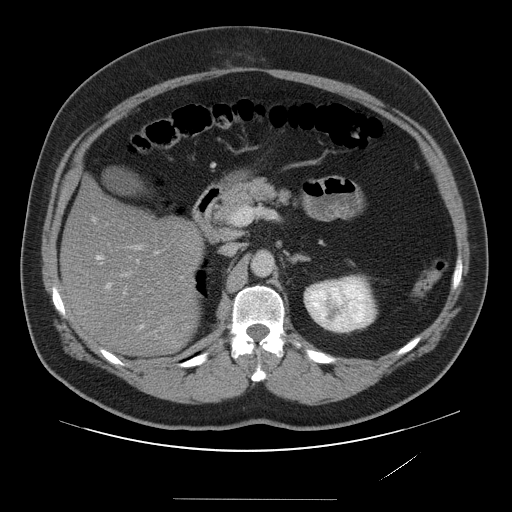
Picture 1: Axial slice of a contrast-enhanced CT, soft-tissue window (W 400, L 40).
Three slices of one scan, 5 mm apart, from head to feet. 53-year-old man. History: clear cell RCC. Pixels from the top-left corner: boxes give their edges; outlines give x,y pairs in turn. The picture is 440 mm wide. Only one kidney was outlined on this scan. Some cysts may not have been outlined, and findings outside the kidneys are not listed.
FINDINGS:
1. A mass in the upper pole of the left kidney is seen (10 × 9 mm, mean 65 HU); box (left=326, top=310, right=335, bottom=320).
2. Left kidney: 66 mm in long axis; outline (351,274,366,276,377,309,373,323,362,329,340,333,329,331,313,321,303,301,306,286).
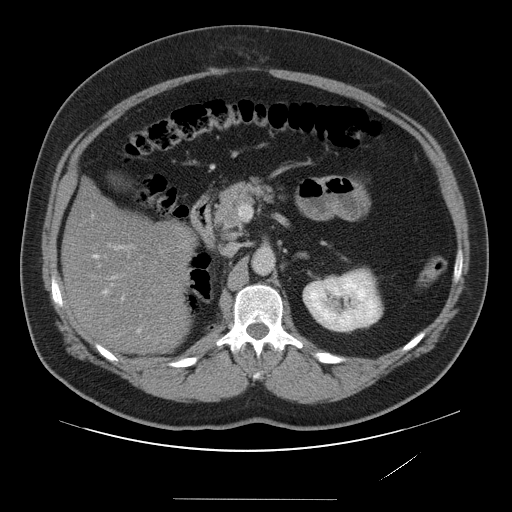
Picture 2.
FINDINGS: The picture shows the left kidney, 72 × 59 mm; outline (363,266,369,268,376,278,383,307,377,322,351,332,338,332,319,324,312,318,302,297,306,284,331,274,341,275).
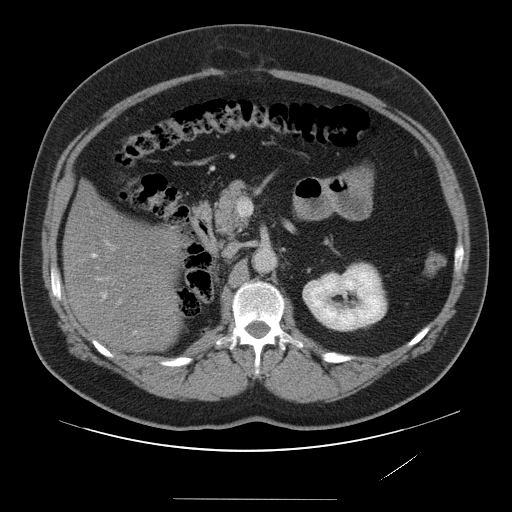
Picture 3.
FINDINGS: The left kidney is seen (76 × 62 mm); outline (356,262,373,264,386,293,387,310,383,318,366,327,339,331,323,325,314,318,302,298,306,282,330,271,341,274,347,265).